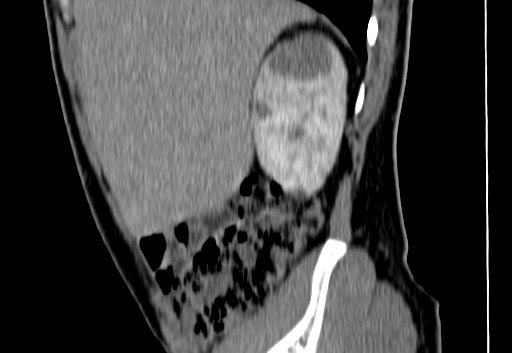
TECHNIQUE: Sagittal reformat of a contrast-enhanced CT (delayed phase), soft-tissue window (W 300, L 70).
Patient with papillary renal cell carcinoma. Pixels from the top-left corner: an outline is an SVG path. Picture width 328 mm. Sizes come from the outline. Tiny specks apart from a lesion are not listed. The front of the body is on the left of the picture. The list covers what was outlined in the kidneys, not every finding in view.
FINDINGS: The right kidney is seen (104 mm in long axis); outline M330 39L340 51L347 69V107L340 145L333 168L321 189L310 197L292 196L283 192L279 184L267 178L257 160L250 120L254 86L264 58L277 44L268 59L269 69L288 81L302 82L329 75L334 66Z.